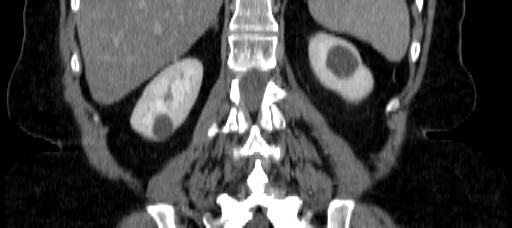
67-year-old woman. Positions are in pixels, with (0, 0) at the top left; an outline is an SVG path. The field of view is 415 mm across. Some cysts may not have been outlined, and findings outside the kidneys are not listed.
FINDINGS:
1. Right renal cyst: 2.1 cm in long axis, about 30 HU; outline M157 114H166L172 121L173 131L165 138H157L153 134V124Z.
2. The picture shows the right kidney, about 175 HU; outline M189 55L199 59L203 65L202 82L191 109L178 128H174L167 114L158 113L152 123V133L159 140L145 138L131 128V111L144 87L155 74L172 62Z.
3. Left kidney: mean 165 HU; outline M323 31L353 43L373 78L371 91L358 101H347L316 79L308 57V41L312 34Z.
4. Left renal cyst: 3.0 cm in long axis, about 30 HU; outline M339 44L345 46L351 50L356 56L358 66L353 76L347 79H338L328 70L325 64L328 49L331 46Z.
Coronal reformat of a delayed-phase CT, soft-tissue window (W 400, L 90).